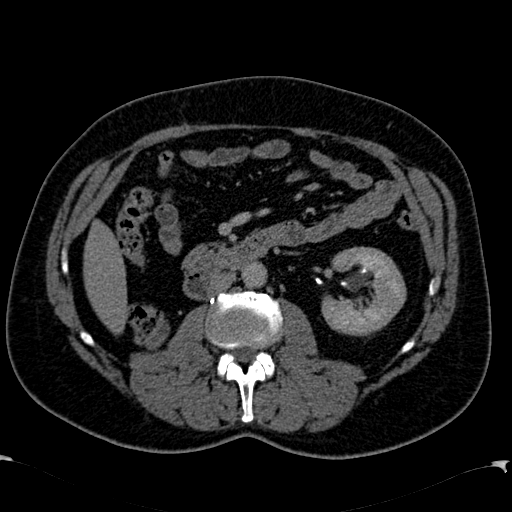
Picture 1: Contrast-enhanced CT (delayed phase), axial slice, soft-tissue window (W 450, L 110), mean of 3 thin slices.
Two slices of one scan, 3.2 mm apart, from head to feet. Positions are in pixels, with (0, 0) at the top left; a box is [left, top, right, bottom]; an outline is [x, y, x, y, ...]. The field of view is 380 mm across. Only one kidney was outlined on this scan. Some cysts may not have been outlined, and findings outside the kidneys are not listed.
The left kidney is seen (69 × 63 mm); outline [354, 247, 374, 248, 387, 254, 402, 276, 406, 290, 404, 302, 392, 319, 381, 329, 363, 335, 345, 333, 331, 328, 321, 311, 321, 300, 324, 294, 336, 299, 340, 295, 351, 299, 359, 296, 370, 298, 370, 291, 372, 290, 366, 285, 353, 291, 341, 284, 342, 280, 357, 271, 358, 267, 355, 266, 344, 272, 333, 271, 329, 278, 324, 275, 335, 254].
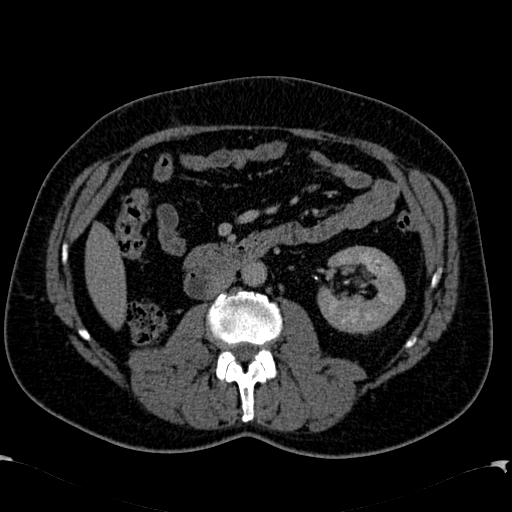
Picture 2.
The left kidney (part 1 of 2) is seen (7 × 4 mm); box [343, 279, 351, 284]. The left kidney (part 2 of 2) is seen (67 mm in long axis); outline [355, 246, 375, 248, 389, 256, 402, 276, 405, 289, 404, 299, 395, 314, 384, 325, 368, 333, 353, 333, 331, 326, 322, 316, 317, 301, 319, 287, 330, 286, 323, 273, 328, 268, 329, 258].